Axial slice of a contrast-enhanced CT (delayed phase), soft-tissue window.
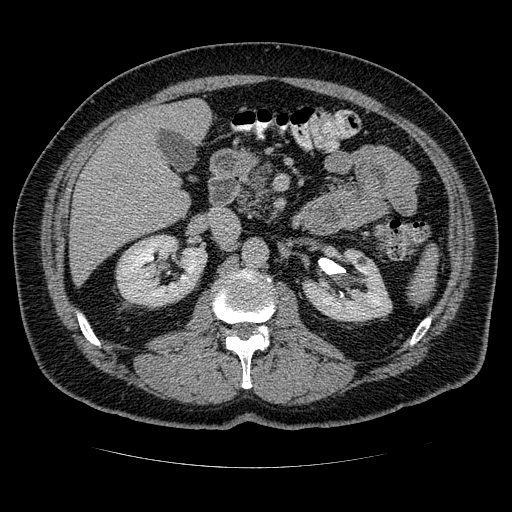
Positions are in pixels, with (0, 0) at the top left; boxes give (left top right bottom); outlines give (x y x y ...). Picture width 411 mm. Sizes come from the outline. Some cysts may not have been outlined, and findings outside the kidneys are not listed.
- Right kidney: 78 mm in long axis; outline (152 235 170 235 178 239 181 248 193 246 205 249 206 263 196 286 177 302 151 308 129 303 121 296 115 276 116 266 122 252 136 242)
- Left kidney: 76 × 59 mm; outline (347 249 355 249 376 265 391 300 391 312 384 317 358 322 332 319 307 299 302 282 305 278 317 280 318 269 335 260)
- Left renal cyst: 8 mm in long axis; box (357 256 366 265)